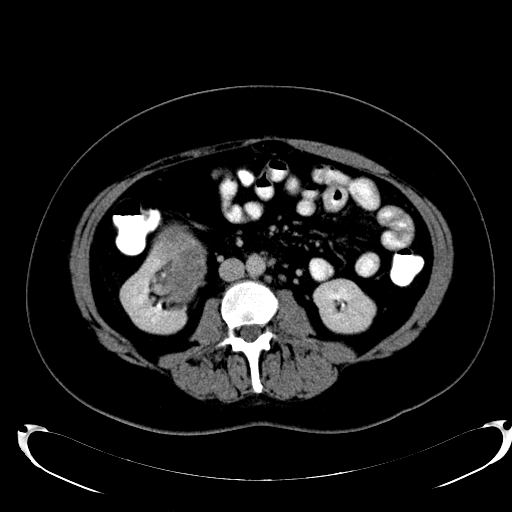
Picture 1: Axial slice of a contrast-enhanced CT, soft-tissue window.
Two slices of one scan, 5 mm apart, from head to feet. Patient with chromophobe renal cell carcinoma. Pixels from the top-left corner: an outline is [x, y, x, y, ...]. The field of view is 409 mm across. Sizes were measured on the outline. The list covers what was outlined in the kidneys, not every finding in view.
- Right kidney: outline [150, 251, 162, 262, 157, 278, 160, 291, 174, 302, 186, 303, 187, 320, 182, 329, 174, 333, 157, 334, 139, 329, 119, 299, 121, 285, 139, 268]
- Mass in the right kidney: 6.5 × 3.9 cm; outline [171, 223, 185, 227, 206, 252, 204, 283, 196, 288, 192, 299, 184, 303, 172, 300, 160, 291, 158, 278, 163, 262, 151, 250, 154, 239, 163, 227]
- Left kidney: 5.3 × 4.3 cm; outline [335, 279, 349, 280, 358, 285, 376, 305, 376, 313, 369, 326, 365, 330, 353, 333, 336, 332, 329, 329, 323, 322, 313, 298, 316, 286]
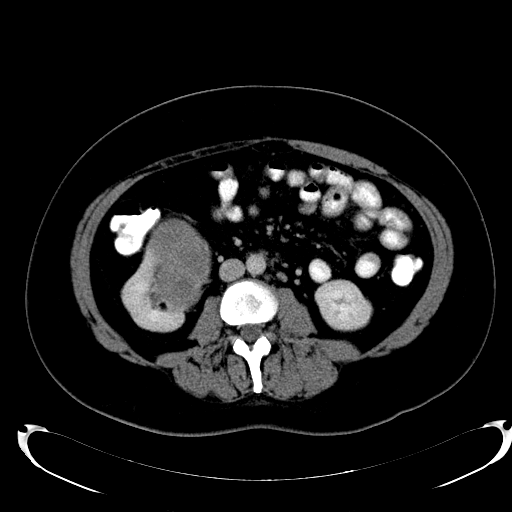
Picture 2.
- Right kidney: outline [145, 254, 151, 262, 151, 291, 155, 297, 172, 308, 187, 310, 183, 323, 176, 330, 163, 332, 141, 328, 134, 323, 122, 302, 122, 287, 138, 268]
- Mass in the right kidney: 7.4 × 5.0 cm; outline [170, 218, 190, 224, 207, 241, 210, 253, 208, 281, 201, 286, 199, 299, 186, 309, 172, 307, 155, 296, 152, 290, 152, 261, 145, 253, 154, 228]
- Left kidney: 4.9 × 3.9 cm; outline [332, 280, 344, 280, 357, 285, 372, 307, 367, 324, 354, 330, 331, 328, 320, 313, 315, 300, 316, 288]